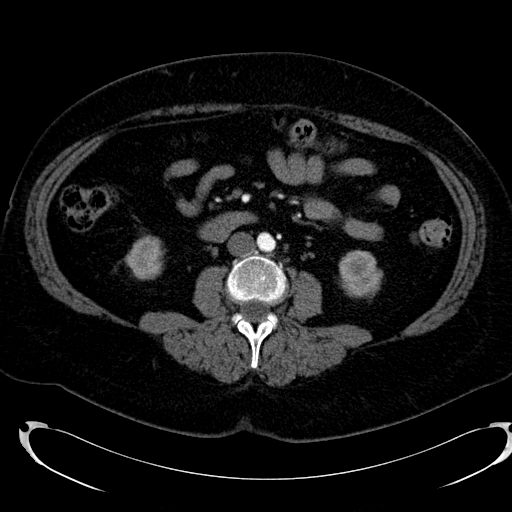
Picture 1: Axial slice of an arterial-phase CT, soft-tissue window.
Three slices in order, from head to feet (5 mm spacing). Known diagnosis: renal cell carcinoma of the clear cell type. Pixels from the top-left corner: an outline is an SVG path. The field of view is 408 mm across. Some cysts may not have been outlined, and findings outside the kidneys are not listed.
[{"finding": "right kidney", "details": "38 × 32 mm", "outline": "M143 235L158 237L165 249L163 269L160 275L153 279H137L124 261V257L133 244Z"}, {"finding": "left kidney", "details": "42 mm in long axis", "outline": "M358 249L371 252L375 258L377 267L382 271L383 275L379 289L372 297H352L346 295L339 284L338 264L341 257L351 250Z"}]
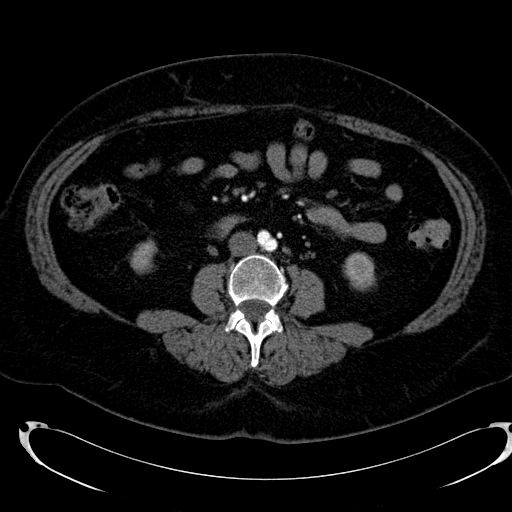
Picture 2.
[{"finding": "right kidney", "details": "30 mm in long axis", "outline": "M151 239L157 249L152 257L153 266L151 271L139 274L130 264V257L136 244Z"}, {"finding": "left kidney", "details": "32 × 26 mm", "outline": "M354 252H362L366 253L372 258L374 264L375 285L363 291H360L350 286L348 280L344 276L343 271V264L345 258L350 254Z"}]
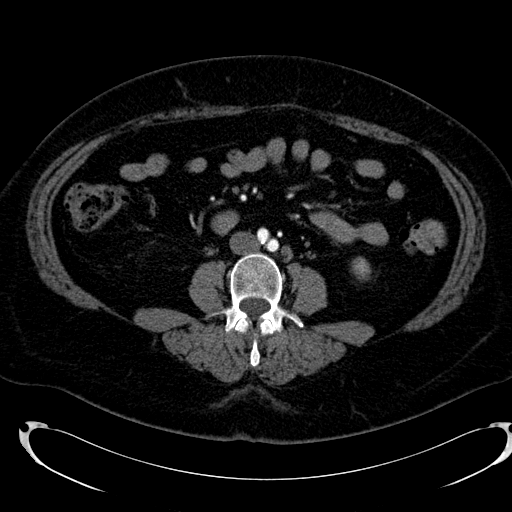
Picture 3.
[{"finding": "left kidney", "details": "20 × 15 mm", "outline": "M359 256L364 258L369 264L371 271L368 279H358L351 271L352 261Z"}]